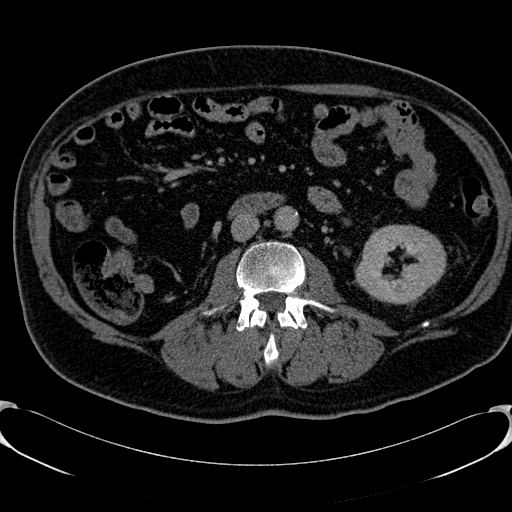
Picture 1: Axial slice of a contrast-enhanced CT (venous phase), soft-tissue window (W 450, L 110).
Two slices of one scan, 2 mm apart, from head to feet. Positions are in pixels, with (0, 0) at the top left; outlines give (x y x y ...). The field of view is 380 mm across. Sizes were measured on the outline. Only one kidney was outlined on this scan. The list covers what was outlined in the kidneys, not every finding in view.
The picture shows the left kidney, 71 × 60 mm, about 115 HU; outline (389 224 410 224 434 234 446 254 446 267 441 278 417 299 408 303 392 303 376 299 356 282 355 270 361 258 365 242 374 230).
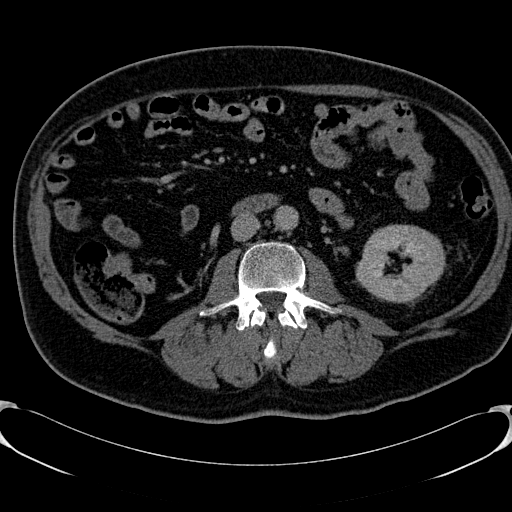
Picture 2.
The left kidney is seen (69 × 59 mm, about 115 HU); outline (390 224 414 225 434 234 440 239 445 254 445 266 440 277 418 297 408 302 380 299 368 292 356 277 356 266 367 240 375 230).